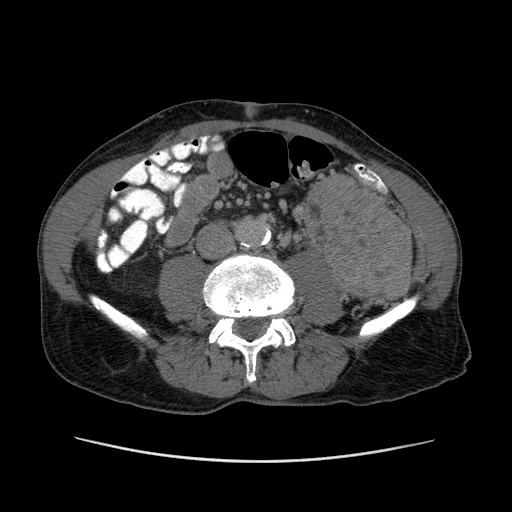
Picture 1: Axial slice of a contrast-enhanced CT (delayed phase), soft-tissue window (W 450, L 110).
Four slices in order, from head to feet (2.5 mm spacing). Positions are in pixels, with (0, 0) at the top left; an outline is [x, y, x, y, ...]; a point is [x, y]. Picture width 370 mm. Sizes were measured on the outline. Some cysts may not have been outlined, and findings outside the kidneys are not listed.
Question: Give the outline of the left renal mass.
Answer: Outline [334, 173, 346, 174, 353, 177, 359, 186, 383, 198, 394, 213, 407, 223, 411, 233, 412, 258, 410, 285, 406, 294, 394, 299, 384, 298, 368, 301, 349, 294, 334, 278, 321, 252, 310, 246, 306, 236, 303, 216, 304, 201, 311, 184], 105 mm in long axis, averaging 85 HU.
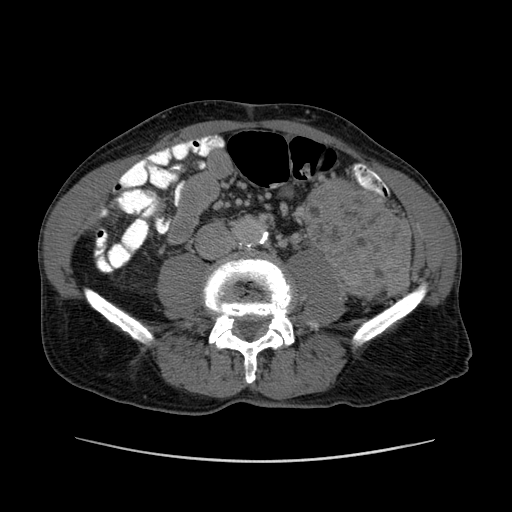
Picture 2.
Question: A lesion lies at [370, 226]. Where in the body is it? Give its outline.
Answer: Left renal mass, 101 × 67 mm, about 85 HU; outline [343, 177, 361, 190, 378, 196, 394, 214, 406, 220, 411, 232, 409, 284, 401, 294, 394, 296, 385, 295, 379, 298, 360, 298, 348, 294, 336, 280, 323, 254, 310, 244, 306, 233, 304, 205, 313, 185, 328, 178].
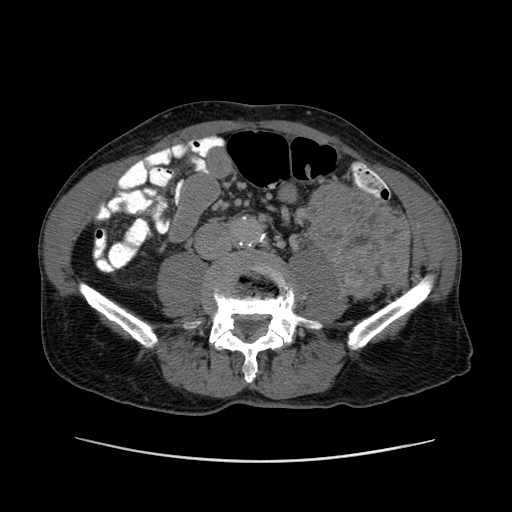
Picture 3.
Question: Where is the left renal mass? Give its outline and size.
Answer: Outline [330, 180, 339, 181, 373, 196, 387, 205, 395, 215, 406, 219, 410, 231, 410, 255, 407, 283, 401, 290, 392, 293, 384, 288, 364, 298, 349, 294, 340, 285, 321, 250, 312, 244, 306, 231, 308, 223, 305, 220, 305, 209, 313, 189], 96 × 66 mm, about 85 HU.
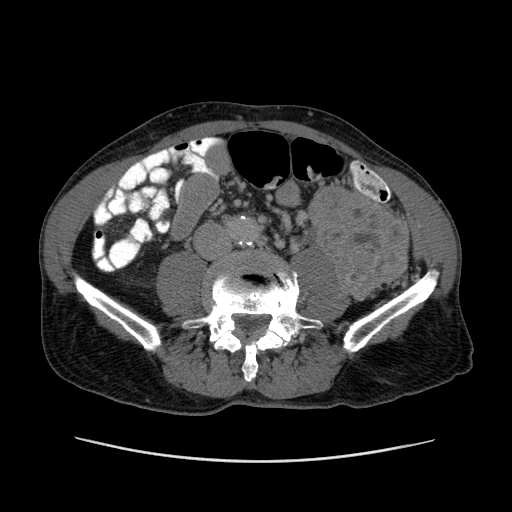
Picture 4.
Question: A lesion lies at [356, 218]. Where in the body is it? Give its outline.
Answer: Left renal mass, 89 mm in long axis, mean 85 HU; outline [332, 183, 357, 192, 382, 205, 394, 215, 402, 218, 407, 224, 409, 246, 406, 272, 401, 279, 389, 283, 383, 282, 379, 289, 367, 296, 354, 296, 342, 288, 332, 264, 313, 242, 307, 211, 309, 203, 318, 188].
The left renal mass proved to be clear cell RCC.